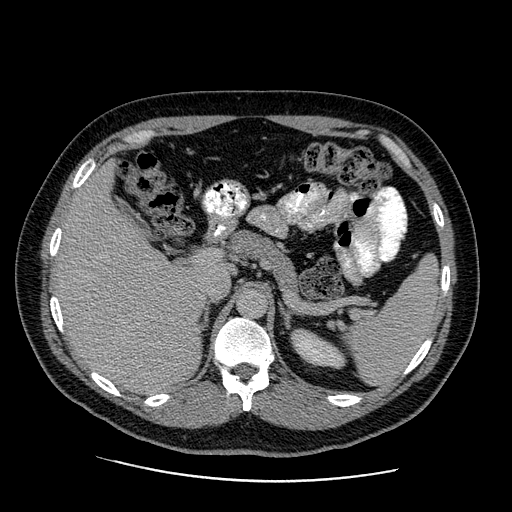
Picture 1: Axial slice of a delayed-phase CT, soft-tissue window (W 360, L 60).
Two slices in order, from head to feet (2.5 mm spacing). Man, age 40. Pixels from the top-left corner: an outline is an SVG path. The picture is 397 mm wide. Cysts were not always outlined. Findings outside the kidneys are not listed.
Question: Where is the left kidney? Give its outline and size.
Answer: Outline M301 328L331 342L343 354L345 365L334 368L314 366L304 361L290 342V332Z, 49 mm in long axis.
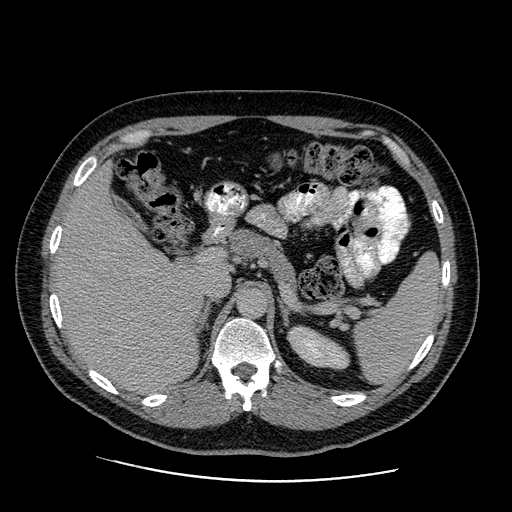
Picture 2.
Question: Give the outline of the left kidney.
Answer: Outline M301 325L338 342L349 355L348 365L342 369L312 366L292 350L286 338L288 331Z, 54 mm in long axis.